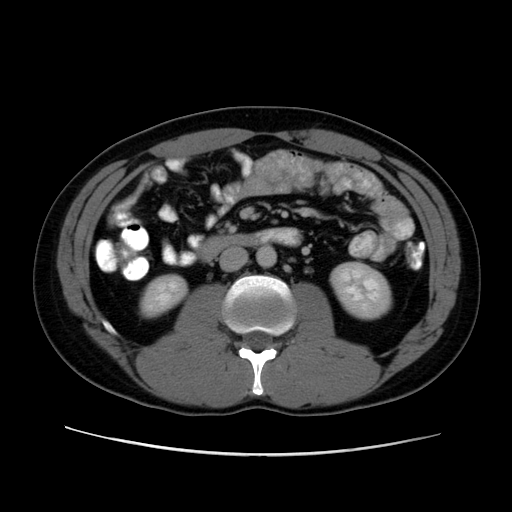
Axial slice of a contrast-enhanced CT, soft-tissue window.
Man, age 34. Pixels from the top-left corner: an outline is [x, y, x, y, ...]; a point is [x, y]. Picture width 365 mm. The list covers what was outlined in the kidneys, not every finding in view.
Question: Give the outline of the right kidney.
Answer: Outline [166, 274, 176, 274, 185, 279, 188, 290, 180, 303, 155, 318, 144, 318, 140, 315, 139, 302, 141, 292, 151, 280], 41 mm in long axis.
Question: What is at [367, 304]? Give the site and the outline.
Answer: Left kidney, 50 × 38 mm; outline [358, 261, 379, 270, 390, 288, 390, 308, 384, 315, 371, 320, 348, 314, 329, 282, 331, 269, 344, 262].